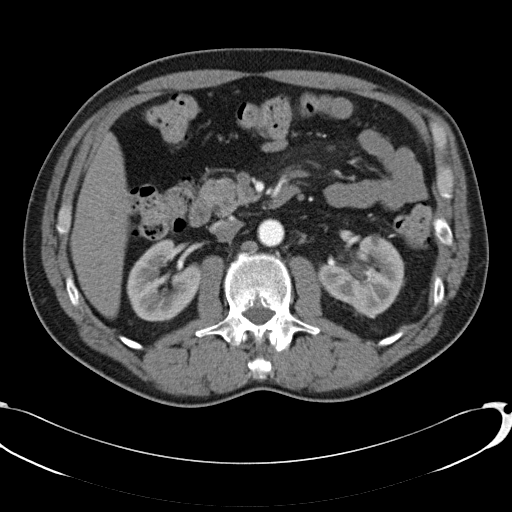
Picture 1: Axial slice of a contrast-enhanced CT (arterial phase), soft-tissue window (W 400, L 50).
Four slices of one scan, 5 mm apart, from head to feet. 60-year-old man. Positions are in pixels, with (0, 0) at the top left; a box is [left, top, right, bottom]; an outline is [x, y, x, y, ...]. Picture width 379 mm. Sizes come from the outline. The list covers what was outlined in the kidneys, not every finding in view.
FINDINGS:
1. The right kidney is seen (63 mm in long axis); outline [170, 239, 187, 253, 184, 266, 192, 263, 198, 264, 198, 288, 194, 298, 173, 317, 166, 320, 147, 320, 136, 314, 127, 290, 129, 275, 136, 261, 151, 245].
2. The picture shows the left kidney, 64 × 59 mm; outline [370, 235, 370, 241, 374, 246, 378, 245, 381, 237, 389, 241, 403, 264, 403, 281, 397, 296, 387, 309, 372, 317, 358, 312, 351, 305, 330, 295, 318, 276, 320, 265, 330, 256, 336, 258, 343, 254, 343, 258, 338, 259, 338, 261, 347, 263, 351, 259, 348, 253, 344, 251, 345, 245, 353, 243, 350, 248, 354, 250, 359, 247, 357, 241].
3. Left renal mass: 9 mm in long axis; box [371, 234, 380, 245].
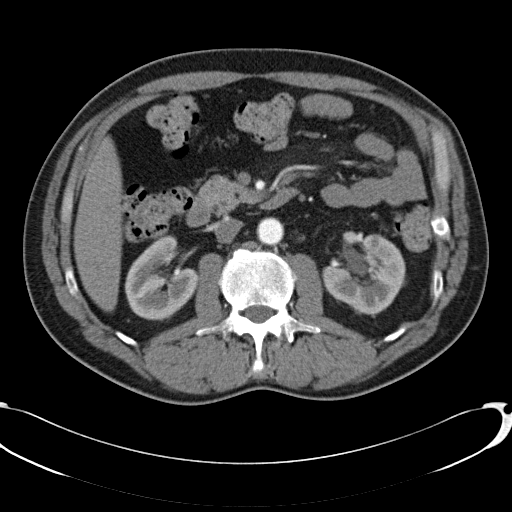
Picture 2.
FINDINGS:
1. Right kidney: 64 × 51 mm; outline [171, 236, 176, 241, 178, 253, 167, 265, 162, 265, 159, 269, 172, 273, 180, 254, 185, 253, 186, 257, 182, 266, 193, 268, 198, 276, 193, 294, 171, 316, 161, 319, 148, 319, 134, 313, 130, 306, 125, 288, 127, 276, 134, 260, 150, 244, 163, 237].
2. Left kidney: 62 × 58 mm; outline [375, 234, 397, 247, 404, 263, 404, 276, 390, 305, 372, 315, 359, 312, 333, 298, 323, 283, 322, 272, 331, 258, 338, 257, 345, 244].
3. A left renal mass is seen (6 × 4 mm); box [372, 236, 377, 243].
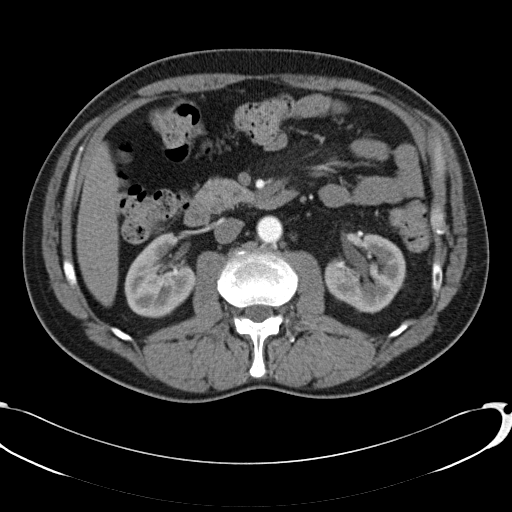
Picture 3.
FINDINGS:
1. The right kidney is seen (65 × 49 mm); outline [171, 233, 178, 239, 169, 252, 173, 254, 182, 245, 184, 246, 185, 263, 195, 276, 193, 288, 183, 302, 167, 314, 157, 317, 138, 314, 130, 307, 125, 293, 129, 268, 136, 256, 155, 237].
2. Left kidney: 61 mm in long axis; outline [352, 234, 375, 234, 387, 239, 399, 249, 404, 260, 405, 272, 401, 286, 388, 305, 375, 312, 361, 311, 337, 299, 325, 283, 326, 265, 333, 258, 344, 257, 342, 243].
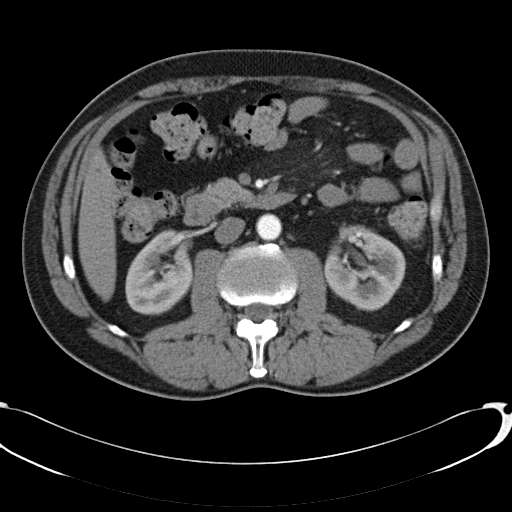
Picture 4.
FINDINGS:
1. The right kidney is seen (67 × 46 mm); outline [165, 230, 179, 232, 187, 244, 191, 266, 191, 280, 186, 292, 163, 312, 147, 314, 133, 310, 126, 295, 126, 280, 131, 262, 142, 247, 160, 232].
2. The left kidney is seen (67 × 59 mm); outline [361, 225, 391, 241, 403, 256, 404, 272, 401, 282, 390, 300, 377, 309, 361, 309, 340, 298, 330, 289, 325, 278, 325, 260, 341, 227].